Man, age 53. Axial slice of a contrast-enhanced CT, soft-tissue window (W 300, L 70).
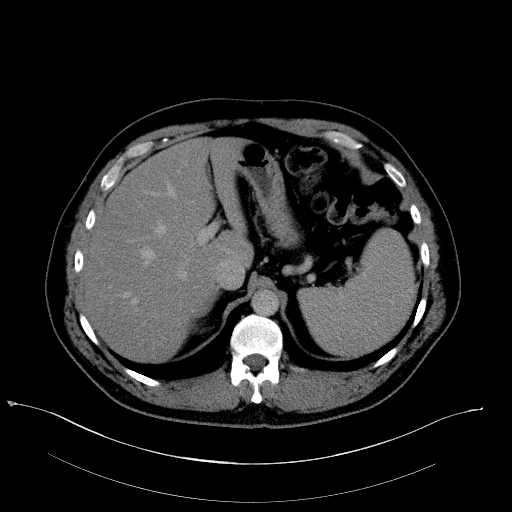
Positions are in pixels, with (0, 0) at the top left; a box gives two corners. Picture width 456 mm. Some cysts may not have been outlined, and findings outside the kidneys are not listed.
FINDINGS: A small part of the tumor in the upper pole of the right kidney is seen; box x1=201 y1=329 x2=204 y2=331.